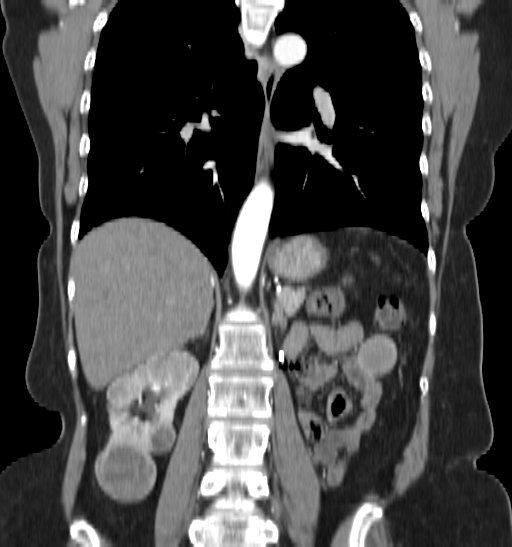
Coronal reformat of an arterial-phase CT, soft-tissue window (W 400, L 40).
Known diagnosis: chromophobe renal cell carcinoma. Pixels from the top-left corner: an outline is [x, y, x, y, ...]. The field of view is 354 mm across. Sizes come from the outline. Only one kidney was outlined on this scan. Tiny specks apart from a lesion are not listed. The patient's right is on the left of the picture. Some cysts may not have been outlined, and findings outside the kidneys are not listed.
Tumor in the right kidney: 6.5 × 4.3 cm, averaging 40 HU; outline [167, 425, 175, 430, 174, 442, 170, 450, 159, 454, 152, 453, 156, 477, 151, 490, 145, 497, 133, 503, 124, 503, 105, 493, 96, 480, 94, 471, 96, 457, 101, 451, 116, 443, 128, 443, 148, 451, 150, 435, 156, 426]. The right kidney is seen; outline [137, 365, 143, 365, 144, 380, 153, 385, 160, 386, 171, 395, 178, 391, 186, 392, 177, 401, 173, 427, 156, 426, 149, 435, 149, 450, 143, 450, 127, 442, 106, 446, 111, 431, 107, 409, 126, 407, 136, 398, 140, 383, 127, 375].